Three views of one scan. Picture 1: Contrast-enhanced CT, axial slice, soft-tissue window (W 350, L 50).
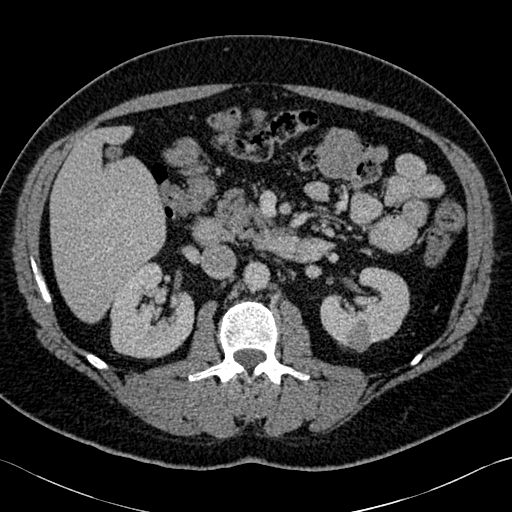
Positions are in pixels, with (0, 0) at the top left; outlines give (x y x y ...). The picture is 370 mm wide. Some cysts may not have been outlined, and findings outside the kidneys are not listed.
FINDINGS:
1. The picture shows the right kidney, 7.0 × 6.0 cm, about 95 HU; outline (155 264 162 274 158 285 166 287 166 295 158 318 151 324 169 317 173 309 170 306 171 296 177 291 186 293 193 302 191 330 180 346 159 357 141 358 119 353 111 342 111 312 116 294 141 267).
2. The picture shows a mass in the middle part of the left kidney, 2.2 × 1.9 cm, about 50 HU; outline (359 321 367 323 371 334 371 343 361 351 349 347 346 336 348 330).
3. The picture shows the left kidney, mean 95 HU; outline (365 268 383 269 402 277 407 286 409 305 399 328 389 337 370 344 372 333 368 324 359 320 348 330 345 336 348 346 344 346 338 344 324 329 320 310 327 296 338 296 342 305 356 310 377 299 377 294 372 287 359 281 360 273).
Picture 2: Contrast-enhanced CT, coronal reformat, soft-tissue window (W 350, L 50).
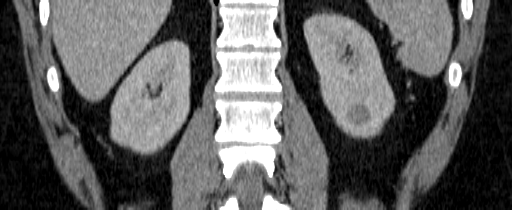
FINDINGS:
1. Right kidney: 8.8 × 5.3 cm, about 95 HU; outline (171 39 182 41 189 50 189 109 183 123 161 148 148 154 142 154 116 142 110 131 110 111 119 86 149 50).
2. The left kidney is seen (9.9 cm in long axis, about 90 HU); outline (331 11 349 17 365 28 375 42 394 100 390 115 377 134 368 137 356 137 348 134 336 124 322 96 320 77 308 49 303 28 305 19 312 14).
3. A mass in the middle part of the left kidney is seen (1.9 × 1.7 cm, averaging 45 HU); outline (358 102 362 102 371 112 371 117 368 123 362 126 357 126 353 123 349 123 346 116 346 113 349 108).
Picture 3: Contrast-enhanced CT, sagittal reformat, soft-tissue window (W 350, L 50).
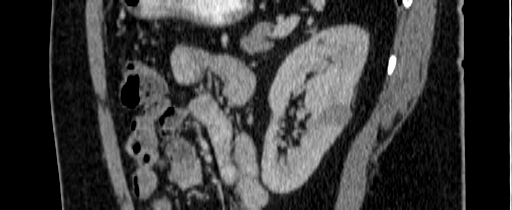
FINDINGS:
1. The left kidney is seen (mean 90 HU); outline (356 25 363 28 368 36 368 49 350 106 334 101 320 113 324 123 343 128 306 181 290 192 272 192 262 179 265 135 271 120 270 89 282 61 298 44 326 28).
2. A mass in the middle part of the left kidney is seen (2.3 × 1.9 cm, averaging 45 HU); outline (334 102 339 102 345 105 351 111 351 115 347 123 343 126 335 126 331 123 324 123 321 120 322 111).
Over the whole scan the mass in the middle part of the left kidney measures 2.2 × 1.9 cm across and 1.8 cm from top to bottom, about 3.4 mL. Its size fits the recorded stage, pT1a.
IMPRESSION: Pathology of the mass in the middle part of the left kidney: papillary renal cell carcinoma.